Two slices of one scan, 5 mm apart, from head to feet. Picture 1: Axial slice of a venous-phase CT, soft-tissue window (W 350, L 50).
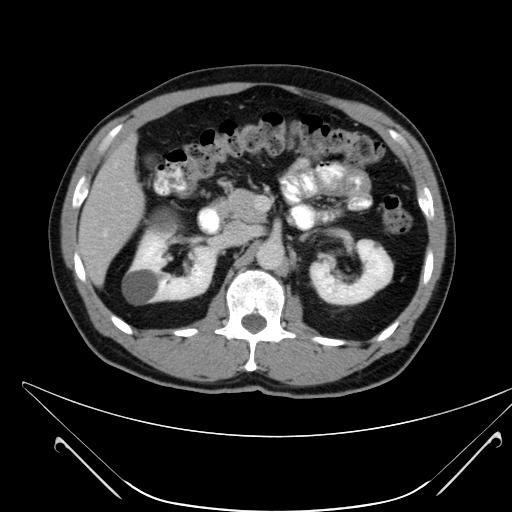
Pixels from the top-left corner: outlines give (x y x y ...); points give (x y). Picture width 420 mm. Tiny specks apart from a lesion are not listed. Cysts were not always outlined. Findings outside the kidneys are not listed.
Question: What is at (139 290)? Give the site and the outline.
Answer: Cyst in the right kidney, 33 mm in long axis, mean 10 HU; outline (139 269 150 269 155 272 158 279 157 290 154 297 145 303 136 304 129 302 123 293 123 278 125 273).
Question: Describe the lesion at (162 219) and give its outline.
Answer: Right renal mass, 31 mm in long axis, about 25 HU; outline (165 207 175 210 183 227 180 232 164 234 146 229 146 221 155 210).
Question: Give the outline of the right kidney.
Answer: Outline (144 230 164 235 179 233 185 237 197 236 217 250 217 262 205 293 182 301 147 303 158 290 157 274 149 268 126 272).
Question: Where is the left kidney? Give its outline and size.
Answer: Outline (344 240 372 240 373 248 382 246 393 263 393 271 390 283 371 298 351 305 326 303 316 293 310 281 309 268 318 253 343 249), 70 × 54 mm.
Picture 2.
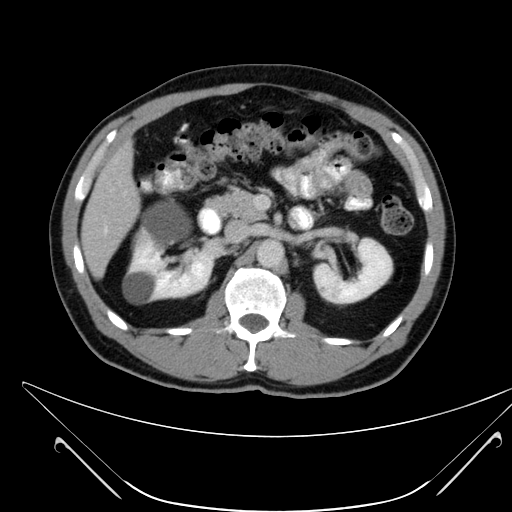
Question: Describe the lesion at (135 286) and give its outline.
Answer: Cyst in the right kidney, 31 × 29 mm, mean 10 HU; outline (138 271 150 272 154 274 155 278 154 290 148 302 144 303 132 303 124 296 123 292 123 280 125 274 130 272).
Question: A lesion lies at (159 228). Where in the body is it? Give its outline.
Answer: Right renal mass, 54 mm in long axis, about 25 HU; outline (166 197 173 198 191 221 191 229 186 239 173 243 165 248 156 248 149 240 132 248 134 234 141 225 141 215 147 208).
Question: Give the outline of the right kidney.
Answer: Outline (184 240 206 241 215 260 207 286 197 293 183 298 148 302 155 290 154 274 144 270 126 273 132 249 149 241 156 249 165 249 165 254 170 256 186 250 186 248 180 246), 74 mm in long axis.
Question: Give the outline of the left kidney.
Answer: Outline (368 237 377 240 392 261 393 270 388 282 355 303 338 304 325 301 318 293 313 278 313 267 320 261 322 253 330 248 335 251 345 279 356 271 359 265 347 240), 67 × 49 mm.
Pathology of the right renal mass: papillary RCC.